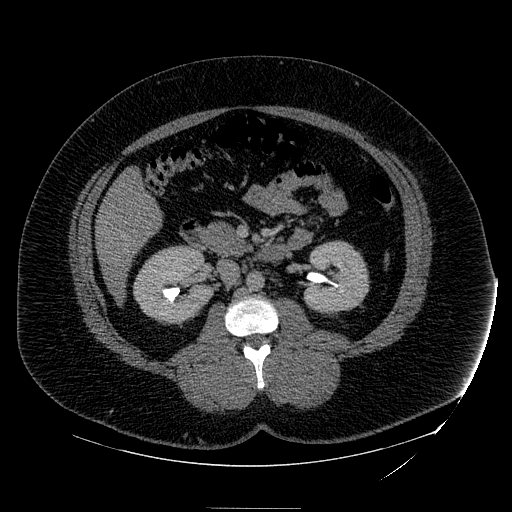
Picture 1: Contrast-enhanced CT, axial slice, soft-tissue window (W 400, L 90).
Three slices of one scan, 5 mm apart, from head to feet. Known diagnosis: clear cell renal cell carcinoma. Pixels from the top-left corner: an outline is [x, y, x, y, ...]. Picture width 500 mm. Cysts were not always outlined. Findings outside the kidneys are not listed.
Right kidney: 83 mm in long axis; outline [184, 245, 199, 250, 209, 274, 204, 283, 213, 289, 210, 300, 196, 316, 178, 324, 158, 322, 147, 316, 133, 293, 135, 277, 145, 260, 159, 250]. The picture shows the left kidney, 75 × 69 mm; outline [329, 241, 345, 241, 359, 251, 365, 262, 369, 279, 368, 292, 360, 305, 349, 310, 323, 313, 310, 309, 303, 298, 306, 287, 303, 283, 307, 281, 308, 272, 305, 268, 309, 263, 310, 252].
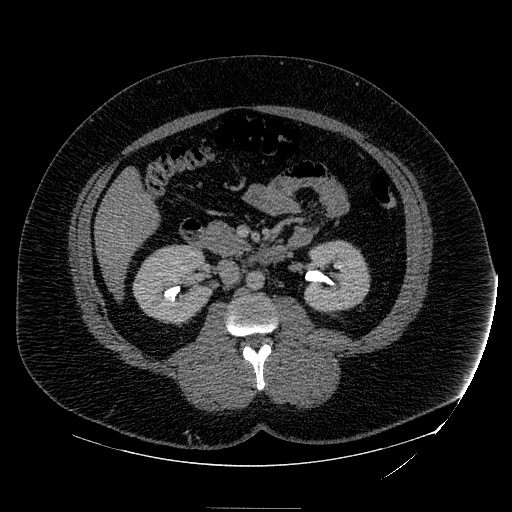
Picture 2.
The picture shows the right kidney, 83 mm in long axis; outline [173, 244, 184, 244, 202, 251, 208, 271, 208, 277, 204, 280, 209, 282, 212, 293, 200, 311, 186, 322, 178, 324, 162, 322, 147, 316, 133, 295, 132, 284, 142, 261, 155, 250]. The picture shows the left kidney, 75 × 70 mm; outline [326, 241, 346, 241, 359, 249, 367, 264, 369, 290, 362, 302, 349, 309, 322, 312, 313, 309, 303, 297, 308, 283, 304, 279, 304, 266, 310, 262, 308, 252, 311, 247].
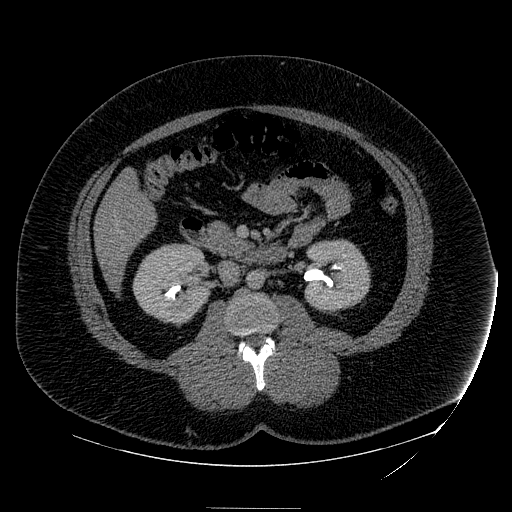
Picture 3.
Right kidney: 82 mm in long axis; outline [164, 244, 189, 244, 202, 252, 208, 268, 208, 274, 204, 278, 209, 281, 210, 295, 192, 319, 181, 324, 163, 322, 147, 315, 139, 306, 132, 288, 141, 261, 151, 250]. Left kidney: 75 mm in long axis; outline [344, 239, 360, 249, 368, 264, 369, 290, 360, 302, 353, 306, 333, 312, 320, 311, 310, 306, 304, 296, 307, 284, 303, 279, 304, 267, 311, 261, 307, 256, 307, 249, 319, 241].